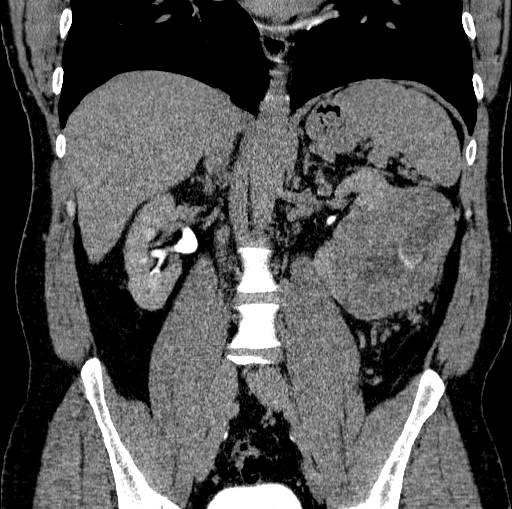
Coronal reformat of a delayed-phase CT, soft-tissue window (W 300, L 70).
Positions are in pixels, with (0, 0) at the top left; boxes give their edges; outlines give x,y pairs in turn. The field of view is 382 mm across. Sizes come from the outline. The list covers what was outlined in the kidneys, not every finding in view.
| Finding | Details | Position |
|---|---|---|
| Right kidney | 89 × 44 mm, about 90 HU | outline (169,193,176,204,185,203,191,210,184,222,179,255,181,270,162,307,148,310,139,306,128,289,129,276,125,268,124,248,127,234,139,210,157,195) |
| Left kidney (part 1 of 3) | – | outline (326,242,322,249,322,274,320,274,318,273,318,270,315,266,314,259,317,249) |
| Left kidney (part 2 of 3) | 13 × 8 mm | box (left=326, top=214, right=337, bottom=226) |
| Left kidney (part 3 of 3) | about 85 HU | outline (360,168,375,169,392,185,367,206,350,212,348,205,341,209,331,208,324,202,333,197,332,193,327,196,330,189) |
| Tumor in the left kidney | 115 mm in long axis, mean 55 HU | outline (422,183,430,184,436,192,441,193,458,214,454,223,452,242,441,267,437,270,435,283,424,301,409,309,376,319,356,318,332,296,321,277,324,245,331,238,334,229,345,215,367,206,390,188,412,188) |
Pathology of the tumor in the left kidney: renal cell carcinoma of the clear cell type.